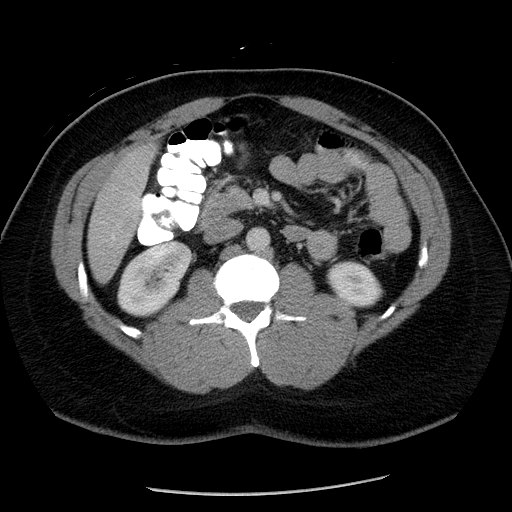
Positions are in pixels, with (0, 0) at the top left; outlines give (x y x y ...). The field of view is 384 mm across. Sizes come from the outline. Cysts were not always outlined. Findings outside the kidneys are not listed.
| Finding | Details | Position |
|---|---|---|
| Right kidney | 68 × 43 mm | outline (172 241 189 247 190 263 176 293 167 304 147 316 132 315 120 308 117 300 120 279 133 257 148 248) |
| Left kidney | 46 mm in long axis | outline (344 261 353 261 366 266 380 284 383 292 381 297 367 307 355 307 332 292 326 276 328 269) |
Contrast-enhanced CT (venous phase), axial slice, soft-tissue window.